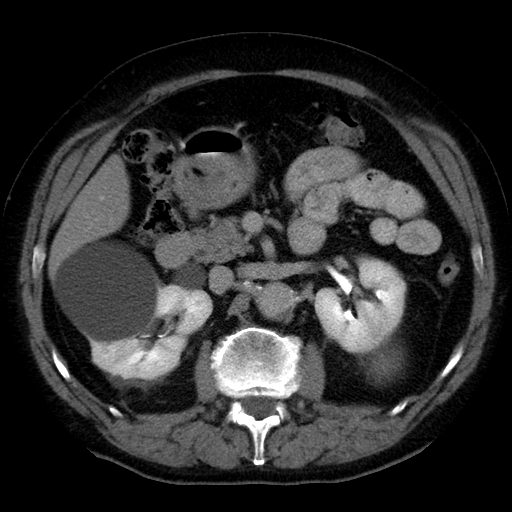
Picture 1: Axial slice of a contrast-enhanced CT (delayed phase), soft-tissue window.
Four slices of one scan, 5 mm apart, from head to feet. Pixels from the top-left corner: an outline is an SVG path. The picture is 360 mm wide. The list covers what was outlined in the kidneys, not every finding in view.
- Right kidney: outline M161 283H173L189 292L202 289L208 292L212 301L211 314L201 329L190 336L178 367L164 377L152 380L124 379L104 372L92 362L90 342L85 336L97 342H110L143 332L154 316Z
- Left kidney: 71 × 63 mm; outline M364 255L389 262L401 272L406 285L405 305L397 329L383 335L363 354H354L342 349L325 336L316 315L314 303L315 294L319 288L336 286L331 273L348 264L356 271L354 259Z
- Edge of the left renal mass: 42 mm in long axis; outline M398 330L396 336L405 354L402 368L394 380L375 385L367 377V360L364 354L383 335Z
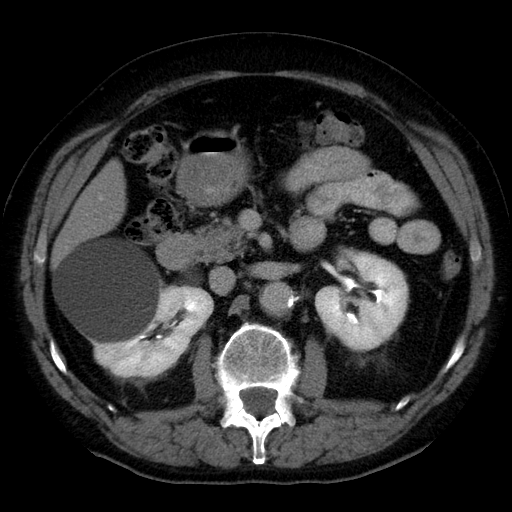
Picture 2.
- Right kidney: outline M174 284L200 287L210 293L213 302L212 313L203 327L193 336L188 349L170 369L152 378L115 377L95 362L93 346L88 339L99 343L126 341L142 333L156 316L163 285Z
- Left kidney: 76 mm in long axis; outline M342 247L367 251L394 262L403 271L409 288V303L396 333L382 345L362 352L350 350L326 333L315 306V295L319 288L337 284L330 272L338 250Z
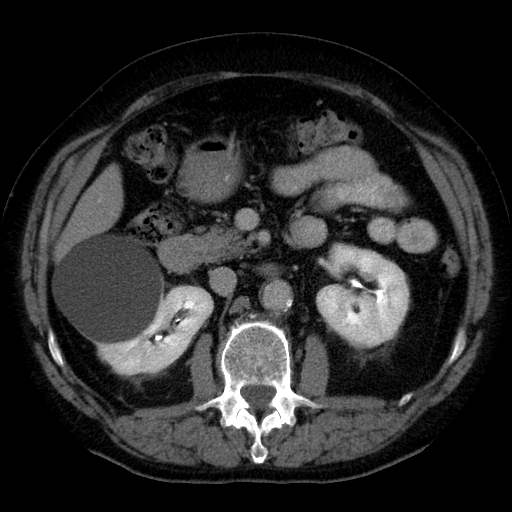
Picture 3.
- Right kidney: outline M177 285H195L211 294L213 308L188 348L169 367L155 374L126 377L112 372L98 358L92 341L108 344L123 342L143 333L155 319L164 289Z
- Left kidney: 79 × 66 mm; outline M334 243L369 248L395 261L404 271L410 290V305L394 338L372 348H355L328 329L318 311L316 295L321 287L336 282L325 269L328 251Z
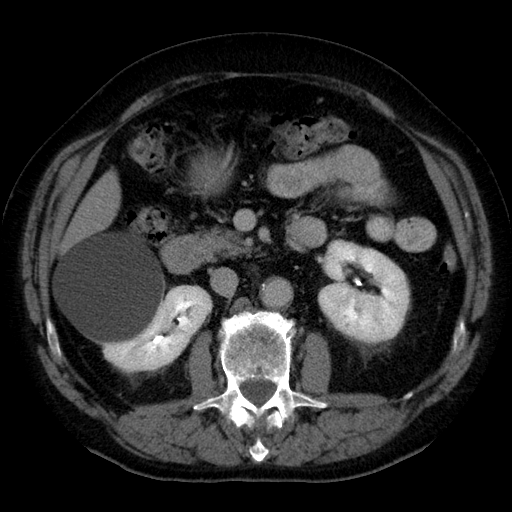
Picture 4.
- Right kidney: outline M178 285H196L209 293L212 302L210 314L172 364L155 371L125 373L114 369L103 357L98 343L128 341L141 334L153 319L167 288Z
- Left kidney: 82 × 64 mm; outline M341 239L372 247L398 263L410 286L411 303L402 329L395 338L376 343L355 341L334 329L323 316L317 299L320 287L331 282L324 274L321 263L326 246L331 240Z